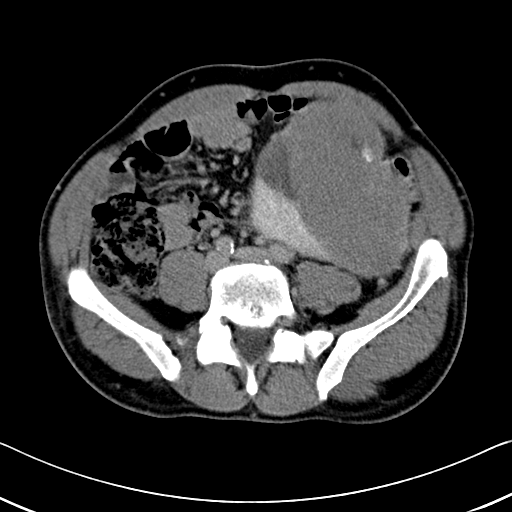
Picture 1: Delayed-phase CT, axial slice, soft-tissue window (W 300, L 70).
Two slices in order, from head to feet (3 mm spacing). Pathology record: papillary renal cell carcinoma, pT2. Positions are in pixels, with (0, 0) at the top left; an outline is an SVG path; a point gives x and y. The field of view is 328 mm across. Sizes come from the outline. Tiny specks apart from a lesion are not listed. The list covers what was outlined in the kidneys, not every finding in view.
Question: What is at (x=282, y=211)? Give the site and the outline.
Answer: Left kidney, averaging 120 HU; outline M255 174L269 190L293 208L319 258L304 255L281 241L266 238L256 231L249 214L250 187Z.
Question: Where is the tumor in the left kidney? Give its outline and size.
Answer: Outline M315 99H330L350 104L372 119L381 132L384 142L382 165L390 176L402 180L409 188L410 218L407 228V249L402 266L389 275L363 278L320 258L312 247L293 208L269 190L256 175L257 156L270 136L283 128L295 111Z, 123 × 84 mm, mean 55 HU.
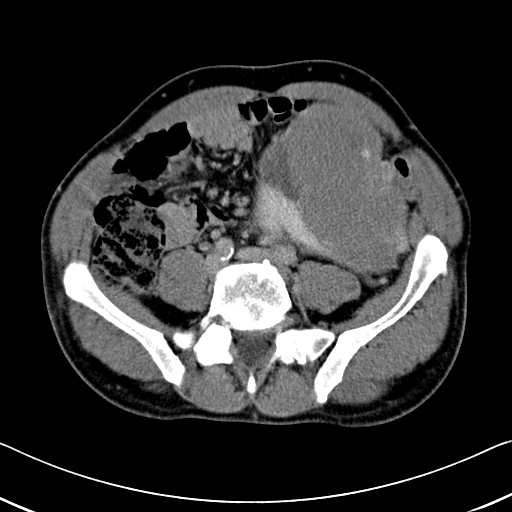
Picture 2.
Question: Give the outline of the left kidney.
Answer: Outline M259 181L279 194L293 208L315 252L262 230L254 213L256 187Z, mean 110 HU.
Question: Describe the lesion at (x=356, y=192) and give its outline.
Answer: Tumor in the left kidney, 119 mm in long axis, mean 60 HU; outline M332 103L354 110L368 119L381 137L379 170L385 178L400 187L407 208L405 241L397 267L388 272L357 273L316 252L293 207L260 180L257 165L263 149L271 141L273 135L286 128L296 112L309 104Z.